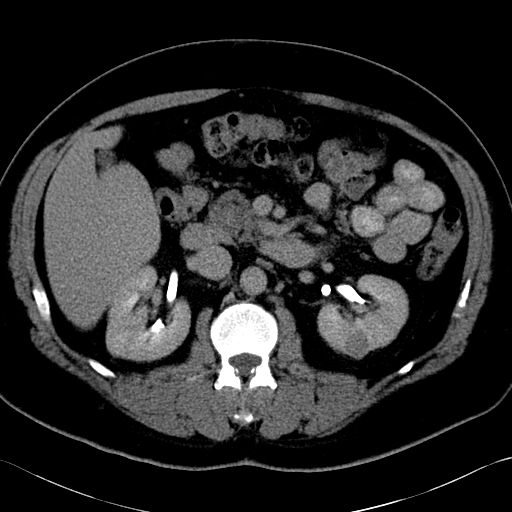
Axial slice of a delayed-phase CT, soft-tissue window (W 300, L 70).
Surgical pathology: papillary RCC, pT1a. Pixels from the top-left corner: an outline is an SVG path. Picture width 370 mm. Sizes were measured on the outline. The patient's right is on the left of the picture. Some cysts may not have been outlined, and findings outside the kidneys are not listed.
Right kidney: 72 × 60 mm; outline M151 265L156 269L159 277L165 279L161 286L162 302L157 317L163 320L166 318L167 310L165 295L169 284L176 288L177 296L183 297L189 305V330L180 346L161 358L137 361L113 356L106 345L107 313L110 303L120 288L138 268Z. Left renal mass: 22 mm in long axis, about 50 HU; outline M354 329L364 330L368 341L367 352L359 358H355L349 355L344 348L345 338L349 331Z. The picture shows the left kidney, 69 × 54 mm; outline M365 274L379 275L400 283L407 296L408 316L388 345L368 351L365 331L355 328L344 338L343 348L347 354L337 352L329 346L318 330L317 318L323 300L330 298L347 307L346 300L336 292L337 286L350 283L354 286L355 281Z.